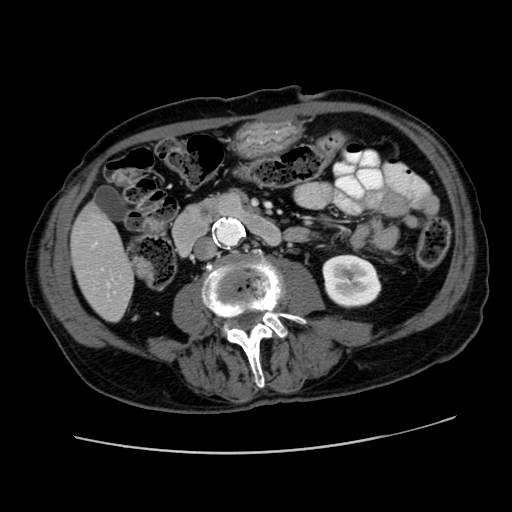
Picture 1: Contrast-enhanced CT, axial slice, soft-tissue window (W 450, L 110).
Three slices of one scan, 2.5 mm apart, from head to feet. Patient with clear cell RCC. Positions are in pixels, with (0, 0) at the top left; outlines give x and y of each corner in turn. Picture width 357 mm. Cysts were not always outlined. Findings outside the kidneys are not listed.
- Left kidney: 4.4 × 3.7 cm; <outline>341 255 353 255 369 261 377 273 381 288 379 295 373 301 361 306 341 306 332 301 326 292 323 273 324 263 332 257</outline>
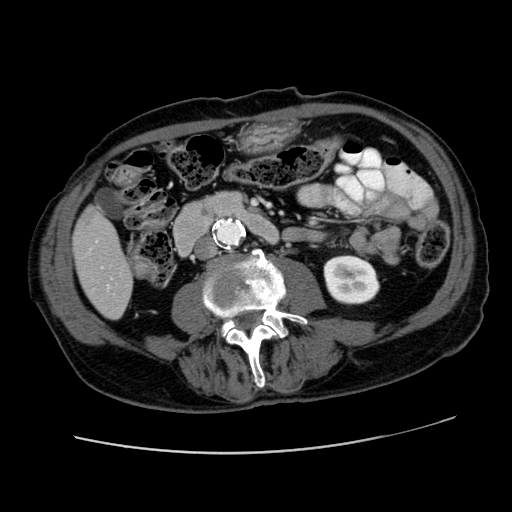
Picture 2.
- Left kidney: 4.2 × 3.4 cm; <outline>340 256 354 256 367 261 377 277 379 287 377 293 363 302 348 303 336 300 330 295 324 273 326 262</outline>
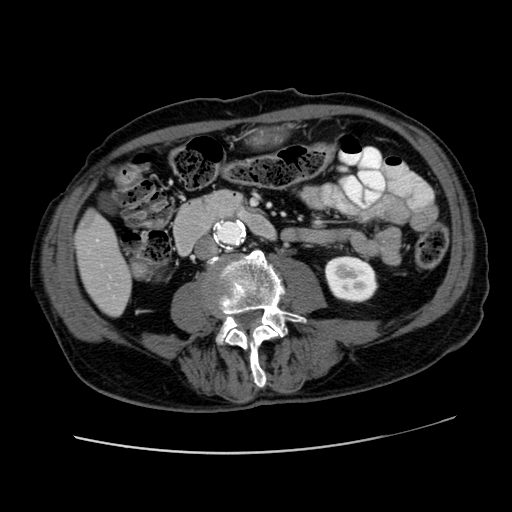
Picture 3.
- Left kidney: 3.9 cm in long axis, mean 235 HU; <outline>344 256 365 261 374 272 377 288 369 298 361 301 345 300 334 296 326 278 325 269 327 262 333 258</outline>